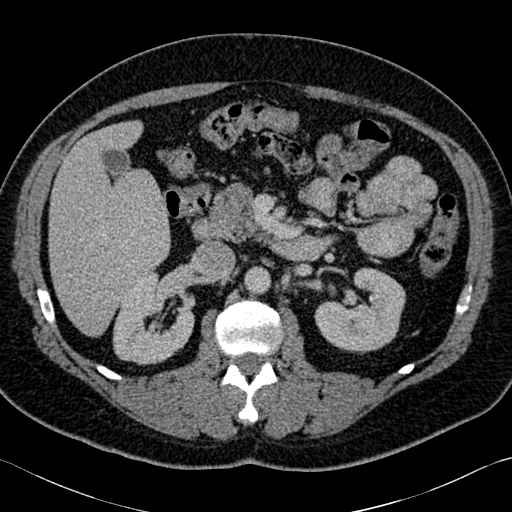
Picture 1: Axial slice of a contrast-enhanced CT, soft-tissue window (W 350, L 50).
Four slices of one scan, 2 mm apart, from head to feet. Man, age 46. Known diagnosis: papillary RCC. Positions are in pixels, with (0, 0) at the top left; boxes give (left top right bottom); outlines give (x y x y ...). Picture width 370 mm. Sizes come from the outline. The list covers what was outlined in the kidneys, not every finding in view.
The right kidney (part 1 of 2) is seen (68 mm in long axis); outline (155 273 159 279 168 281 173 295 165 300 160 313 145 318 145 328 161 331 169 328 175 321 177 312 174 311 184 302 190 304 193 314 191 333 182 348 161 361 142 364 121 359 115 353 113 345 113 331 121 301 137 279). The picture shows the right kidney (part 2 of 2), 4 mm in long axis; box (155 322 160 326). The left kidney (part 1 of 2) is seen (8 × 7 mm); box (346 292 355 302). The left kidney (part 2 of 2) is seen (69 × 58 mm); outline (366 268 388 275 403 288 405 300 399 326 394 337 380 348 363 352 341 349 330 343 322 334 315 322 315 310 328 301 343 304 348 308 361 304 369 305 369 292 361 289 354 282 356 271).
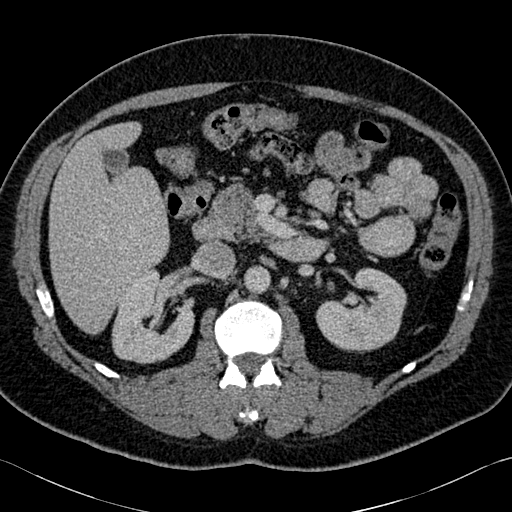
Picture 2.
The right kidney is seen (69 × 57 mm); outline (155 270 160 278 169 282 175 298 173 300 169 297 165 301 160 325 155 325 153 317 144 320 145 327 163 332 176 317 174 309 185 300 191 305 194 316 191 333 183 347 163 359 139 362 120 358 112 345 112 329 119 301 134 279). The picture shows the left kidney (part 1 of 2), 8 × 7 mm; box (347 295 356 303). The picture shows the left kidney (part 2 of 2), 68 × 57 mm; outline (368 268 388 274 402 285 406 296 401 323 394 337 383 345 368 350 347 350 331 343 317 322 319 306 331 300 349 308 361 304 369 305 374 293 355 285 356 274). The picture shows the outer part of the left renal mass, 7 mm in long axis; box (356 333 363 340).
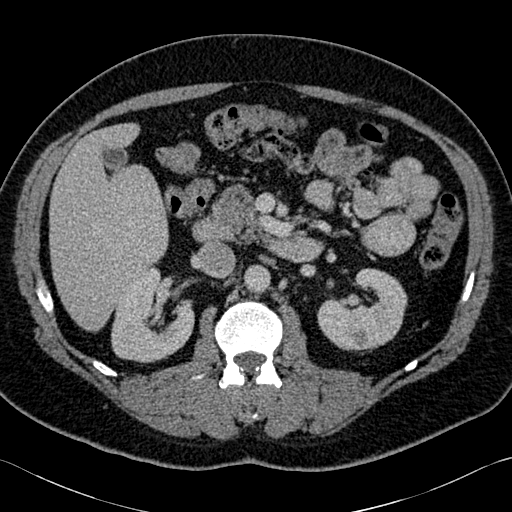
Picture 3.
Right kidney: 70 mm in long axis; outline (155 268 161 278 169 281 170 289 176 295 174 298 167 298 162 306 162 324 158 325 154 317 150 316 146 322 149 327 158 332 164 329 175 319 176 314 173 311 182 300 188 300 191 303 194 314 191 333 181 348 166 357 143 362 119 357 113 350 111 340 118 301 133 279 143 272). The left kidney (part 1 of 2) is seen (8 × 5 mm); box (348 296 357 303). The left kidney (part 2 of 2) is seen; outline (364 269 382 271 400 282 406 295 406 304 398 331 384 344 371 349 349 350 338 347 324 334 318 323 317 315 319 308 325 301 331 299 337 300 350 308 359 305 368 307 372 305 378 299 373 291 364 289 357 285 355 281 358 271). A left renal mass is seen (14 × 10 mm); outline (356 329 362 329 366 333 366 341 362 346 355 344 351 335).
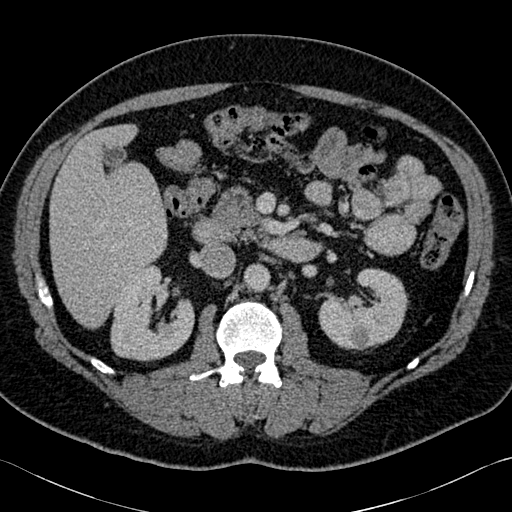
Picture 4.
Right kidney (part 1 of 2): 70 × 58 mm; outline (155 266 160 271 162 281 166 279 168 280 168 295 160 311 152 314 149 327 156 329 157 324 162 319 165 323 170 321 171 312 178 300 187 299 191 302 194 314 191 332 180 348 161 358 139 360 119 356 111 344 111 328 117 300 122 288 137 273). The picture shows the right kidney (part 2 of 2), 4 mm in long axis; box (172 291 176 295). The picture shows the left kidney (part 1 of 2), 6 mm in long axis; box (351 298 358 303). The picture shows the left kidney (part 2 of 2), outline (379 269 398 278 404 287 407 304 400 328 392 337 381 344 365 348 370 339 369 331 363 325 357 324 348 334 357 349 349 349 334 343 322 329 319 312 328 297 334 296 351 307 368 307 376 300 369 287 357 281 361 270). The picture shows a left renal mass, 18 mm in long axis; outline (358 325 363 325 367 328 368 332 369 339 366 347 362 349 358 349 353 346 349 338 349 333 353 327).